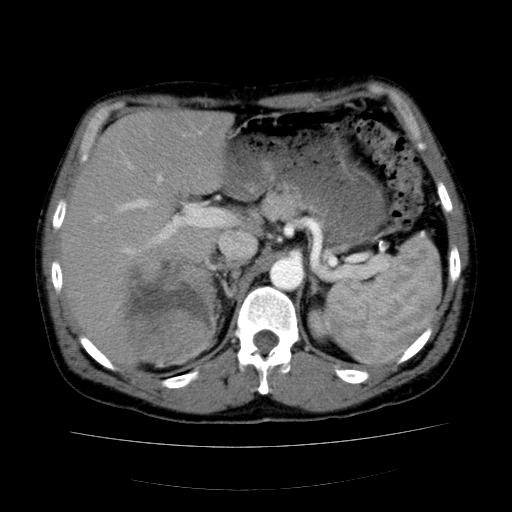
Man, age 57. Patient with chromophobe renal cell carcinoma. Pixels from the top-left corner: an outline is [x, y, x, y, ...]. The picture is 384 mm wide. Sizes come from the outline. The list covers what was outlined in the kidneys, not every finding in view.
[{"finding": "right renal mass", "details": "8.9 cm in long axis, about 60 HU", "outline": "[156, 251, 165, 256, 178, 256, 195, 264, 202, 264, 212, 276, 216, 293, 214, 315, 216, 323, 211, 345, 196, 357, 182, 364, 159, 367, 144, 362, 139, 358, 128, 339, 126, 311, 123, 303, 124, 277, 131, 261, 146, 252]"}, {"finding": "left kidney", "details": "2.5 × 1.4 cm, averaging 85 HU", "outline": "[313, 308, 317, 308, 322, 311, 327, 327, 326, 337, 321, 340, 316, 339, 312, 336, 308, 326, 308, 313]"}]
Contrast-enhanced CT, axial slice, soft-tissue window (W 300, L 70).